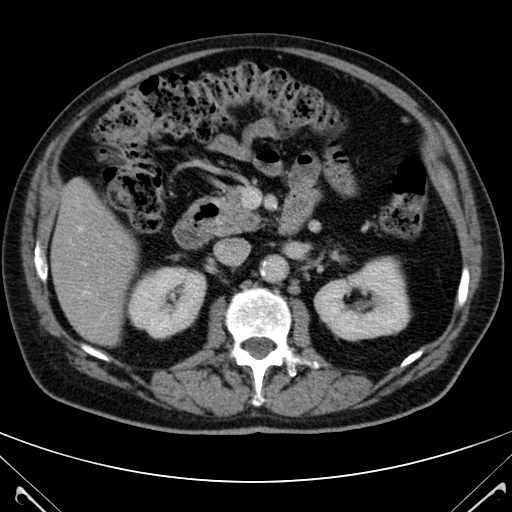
Venous-phase CT, axial slice, soft-tissue window.
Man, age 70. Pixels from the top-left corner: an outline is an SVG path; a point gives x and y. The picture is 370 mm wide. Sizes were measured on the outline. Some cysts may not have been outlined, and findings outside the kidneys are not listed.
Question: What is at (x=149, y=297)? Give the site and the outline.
Answer: Right kidney, 63 mm in long axis; outline M162 267H184L198 271L206 279L207 287L191 326L160 339L131 324L127 306L132 288L142 274Z.
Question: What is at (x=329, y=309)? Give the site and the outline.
Answer: Left kidney, 72 × 61 mm; outline M392 256L399 259L405 277L411 313L407 326L394 334L349 340L335 336L320 320L313 304V298L320 288L331 280L359 270L370 259Z.